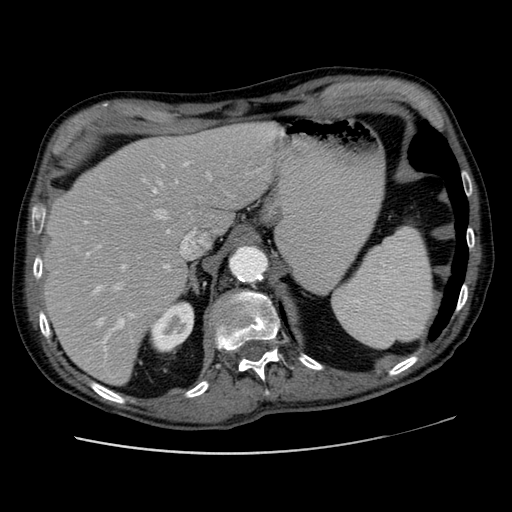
Picture 1: Axial slice of a contrast-enhanced CT, soft-tissue window (W 450, L 110).
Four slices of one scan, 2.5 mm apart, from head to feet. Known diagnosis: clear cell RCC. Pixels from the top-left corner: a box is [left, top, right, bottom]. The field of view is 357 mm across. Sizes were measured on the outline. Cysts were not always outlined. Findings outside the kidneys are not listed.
The picture shows the right kidney, 41 × 25 mm; box [149, 301, 194, 352].
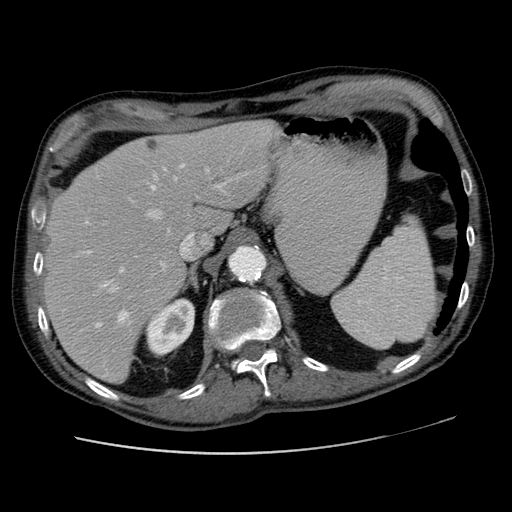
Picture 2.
Right kidney: 46 × 28 mm; box [145, 298, 195, 355].
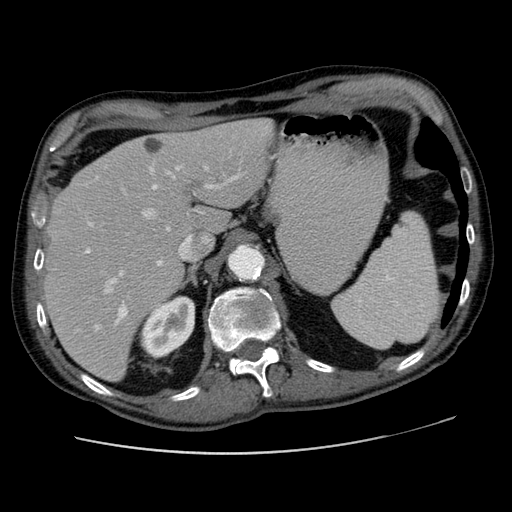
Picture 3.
The picture shows the edge of the right renal mass, 5 × 4 mm; box [151, 366, 156, 372]. The right kidney is seen (49 × 31 mm); box [140, 296, 195, 358].
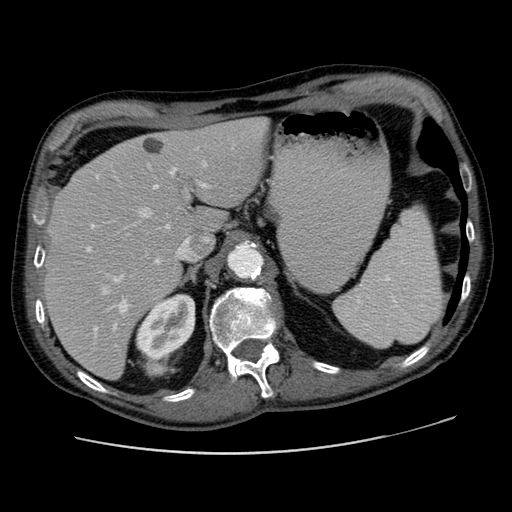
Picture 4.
The picture shows the outer part of the right renal mass, 19 × 16 mm; box [143, 357, 168, 379]. The picture shows the right kidney, 53 mm in long axis; box [134, 294, 195, 358].